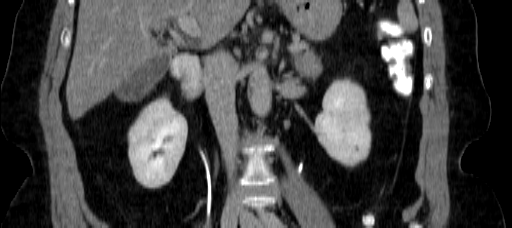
Contrast-enhanced CT (delayed phase), coronal reformat, soft-tissue window (W 400, L 90).
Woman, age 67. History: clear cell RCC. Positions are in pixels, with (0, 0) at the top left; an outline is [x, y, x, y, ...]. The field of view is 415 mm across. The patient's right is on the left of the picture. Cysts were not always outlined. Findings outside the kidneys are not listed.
- Right kidney: 7.7 cm in long axis; outline [159, 96, 167, 96, 175, 110, 186, 120, 185, 146, 175, 172, 167, 184, 160, 187, 144, 187, 132, 172, 128, 155, 128, 130, 148, 102]
- Left kidney: 7.3 × 4.7 cm; outline [343, 77, 362, 87, 370, 115, 370, 150, 363, 162, 357, 165, 341, 165, 332, 159, 319, 144, 314, 130, 325, 93, 333, 80]